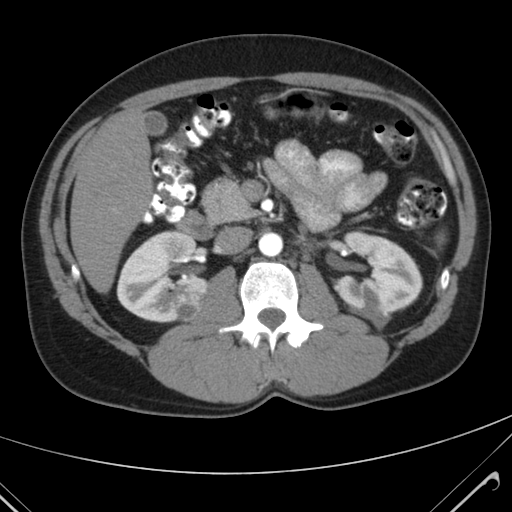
Arterial-phase CT, axial slice, soft-tissue window (W 400, L 40), mean of 3 thin slices.
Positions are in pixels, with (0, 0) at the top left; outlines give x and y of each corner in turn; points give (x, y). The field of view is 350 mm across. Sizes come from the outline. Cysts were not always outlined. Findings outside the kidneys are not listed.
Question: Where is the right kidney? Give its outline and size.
Answer: <outline>162 231 177 231 190 236 195 242 203 269 199 275 206 281 206 290 203 296 188 290 174 295 172 304 177 320 156 322 128 311 117 297 117 284 123 265 150 237</outline>, 6.7 cm in long axis.
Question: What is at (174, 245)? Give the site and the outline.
Answer: Edge of the mass in the right kidney, 1.2 × 0.9 cm; <outline>172 239 177 239 181 246 181 250 178 255 174 255 169 249 170 241</outline>.
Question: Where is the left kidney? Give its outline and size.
Answer: <outline>357 231 384 238 408 253 421 278 420 290 414 301 385 315 363 313 343 301 335 288 338 279 349 275 362 282 370 278 373 269 366 257 347 248 344 239 348 233</outline>, 6.4 cm in long axis.